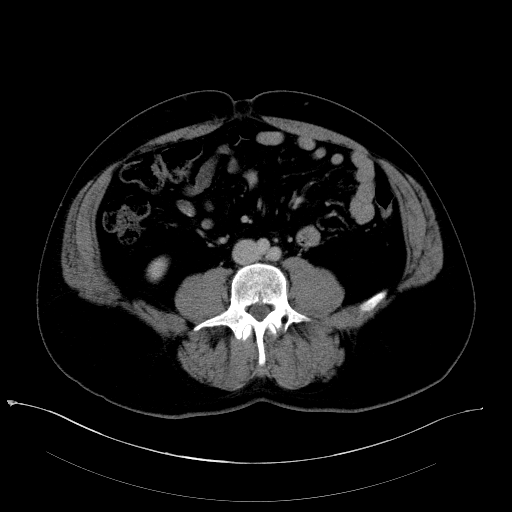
Axial slice of a contrast-enhanced CT, soft-tissue window.
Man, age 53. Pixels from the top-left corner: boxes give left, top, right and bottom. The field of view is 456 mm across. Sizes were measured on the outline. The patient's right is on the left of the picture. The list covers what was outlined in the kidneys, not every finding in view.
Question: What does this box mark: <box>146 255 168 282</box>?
Answer: Right kidney, 27 mm in long axis.